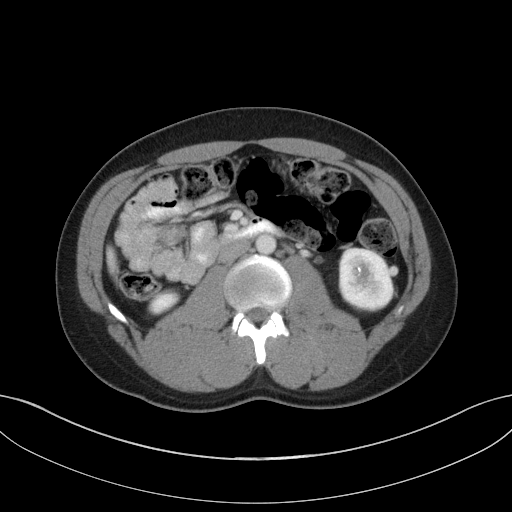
Picture 1: Venous-phase CT, axial slice, soft-tissue window (W 400, L 50).
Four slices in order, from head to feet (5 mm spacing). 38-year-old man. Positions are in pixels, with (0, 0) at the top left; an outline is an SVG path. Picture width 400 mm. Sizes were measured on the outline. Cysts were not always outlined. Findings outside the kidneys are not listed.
Right kidney: 28 × 16 mm; outline M166 290H171L179 293L180 299L178 303L170 310L156 315L151 314L149 312L148 309L149 302L160 292Z. The picture shows the left kidney, 54 mm in long axis; outline M349 248H362L377 252L384 258L389 266L394 286L393 297L384 307L374 311L361 310L354 308L342 298L338 286L339 260L343 251Z.
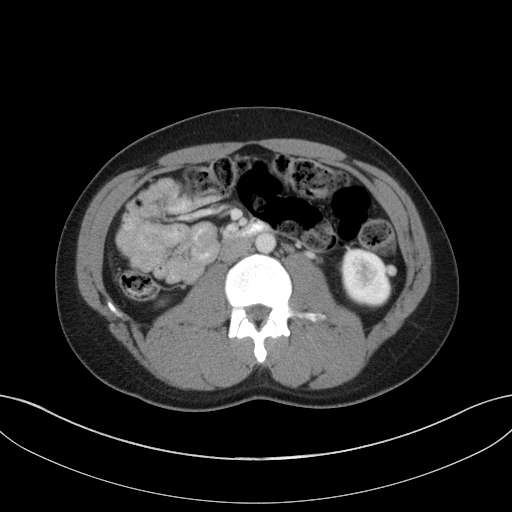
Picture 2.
The picture shows the left kidney, 51 × 38 mm; outline M349 249H361L373 252L379 255L385 263L391 284V292L383 304L377 306L364 305L354 302L347 296L343 288L340 268L344 254Z.
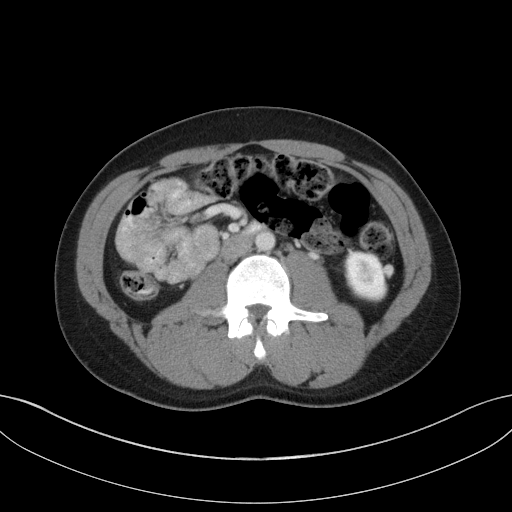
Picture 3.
Left kidney: 46 × 33 mm; outline M348 252H371L379 257L388 288L383 299L374 302L359 299L350 292L343 266Z.
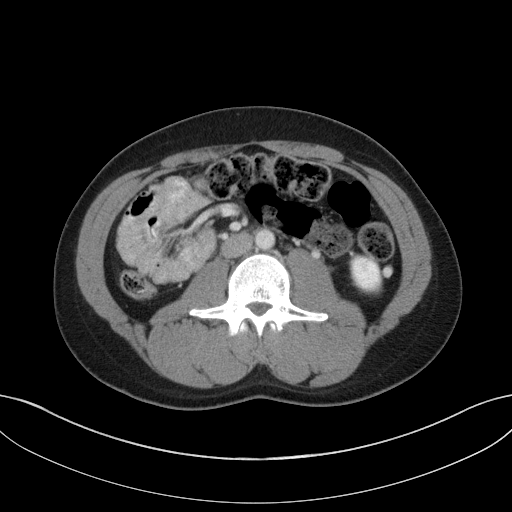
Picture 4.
Left kidney: 36 × 26 mm; outline M355 254L372 256L378 263L382 277L381 290L377 294H366L361 292L352 284L349 273V260Z.